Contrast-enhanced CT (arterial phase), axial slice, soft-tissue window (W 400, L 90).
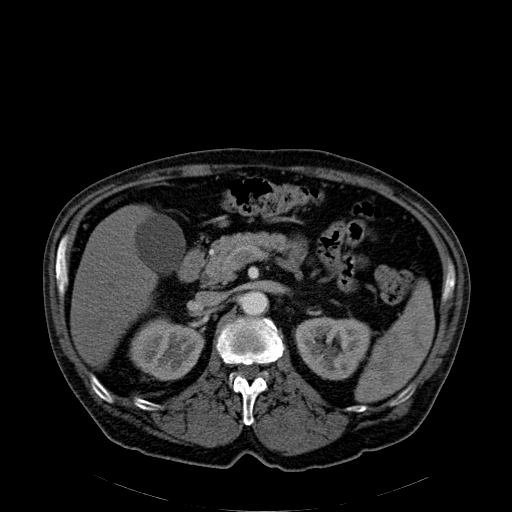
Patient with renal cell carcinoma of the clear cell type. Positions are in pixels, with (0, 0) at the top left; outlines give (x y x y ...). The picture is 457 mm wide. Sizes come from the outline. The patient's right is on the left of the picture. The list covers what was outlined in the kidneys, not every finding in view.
[{"finding": "right kidney", "details": "6.9 × 5.8 cm", "outline": "(159 317 165 317 174 324 188 325 201 333 204 341 192 368 183 376 171 380 159 380 136 367 129 356 130 343 135 333 142 324)"}, {"finding": "left kidney", "details": "6.8 cm in long axis", "outline": "(322 317 355 319 370 329 369 344 365 355 349 376 336 380 324 378 312 371 299 353 295 338 298 324)"}]